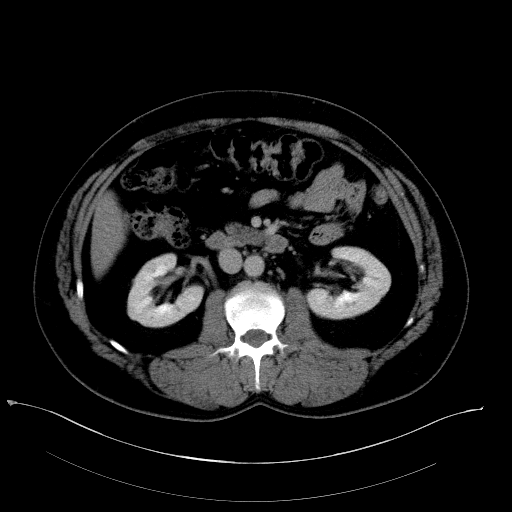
Picture 1: Contrast-enhanced CT, axial slice, soft-tissue window (W 300, L 70).
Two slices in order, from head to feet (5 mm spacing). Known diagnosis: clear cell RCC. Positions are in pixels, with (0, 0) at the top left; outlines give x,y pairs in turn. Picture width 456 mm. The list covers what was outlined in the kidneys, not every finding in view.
FINDINGS:
1. Right kidney: 73 × 62 mm; outline (173,253,177,258,177,265,188,268,192,274,189,283,196,283,204,287,201,301,194,311,177,322,163,327,144,326,131,319,126,311,132,280,147,260,161,254).
2. The left kidney is seen (80 mm in long axis); outline (333,248,363,248,386,267,391,275,389,289,368,311,354,317,331,319,319,317,309,308,305,294,313,283,336,285,349,291,355,283,339,263,331,269,344,277,319,275,328,267).
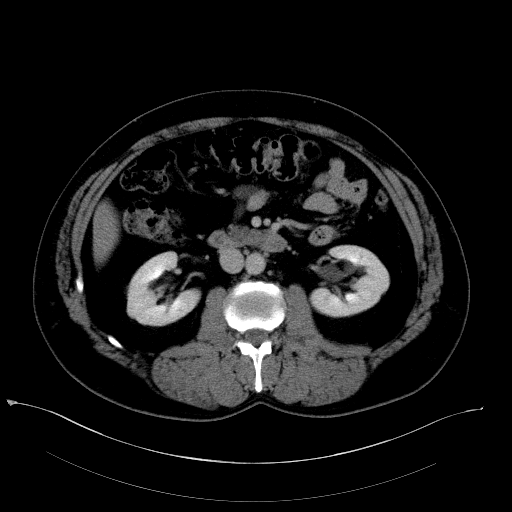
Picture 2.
FINDINGS:
1. The right kidney is seen (72 mm in long axis); outline (173,251,178,255,177,266,181,272,176,274,168,271,164,274,171,277,168,283,174,286,171,292,176,295,189,275,189,281,184,288,199,288,199,301,192,311,174,322,152,326,137,322,126,312,126,290,132,275,148,259,160,253).
2. The picture shows the left kidney, 76 mm in long axis; outline (344,244,368,249,381,260,389,276,389,285,380,300,364,311,344,317,331,317,315,311,309,297,324,280,320,274,323,266,330,263,328,249).